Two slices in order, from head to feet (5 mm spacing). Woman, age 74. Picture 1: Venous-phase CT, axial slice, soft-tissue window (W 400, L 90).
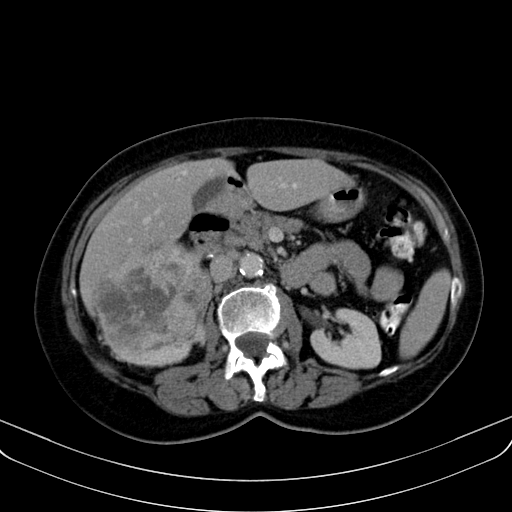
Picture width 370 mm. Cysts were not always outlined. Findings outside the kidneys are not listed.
FINDINGS:
1. Right renal mass: 9.6 cm in long axis, about 80 HU.
2. The picture shows the right kidney, averaging 140 HU.
3. Left kidney: 5.4 × 4.2 cm, about 140 HU.
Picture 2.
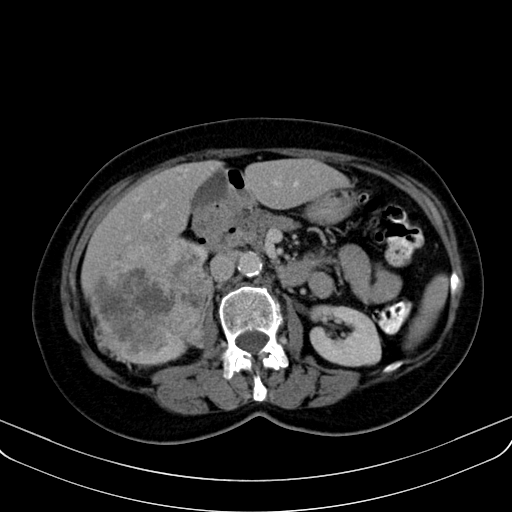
FINDINGS:
1. A right renal mass is seen (10.4 cm in long axis, mean 80 HU).
2. Right kidney: averaging 130 HU.
3. Left kidney: 5.8 cm in long axis, about 145 HU.
IMPRESSION: The right renal mass proved to be renal cell carcinoma of the clear cell type.